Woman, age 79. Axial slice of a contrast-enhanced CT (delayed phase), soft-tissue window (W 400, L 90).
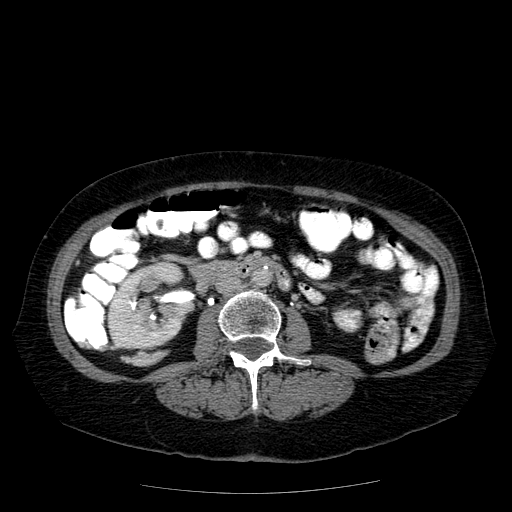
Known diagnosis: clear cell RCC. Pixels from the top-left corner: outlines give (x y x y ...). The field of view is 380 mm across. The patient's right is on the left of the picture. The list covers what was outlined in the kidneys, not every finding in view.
The picture shows the right kidney, 76 × 56 mm; outline (162 262 178 266 182 274 178 300 184 315 178 333 165 344 152 349 129 350 115 347 109 331 108 311 118 287 131 273 142 267).